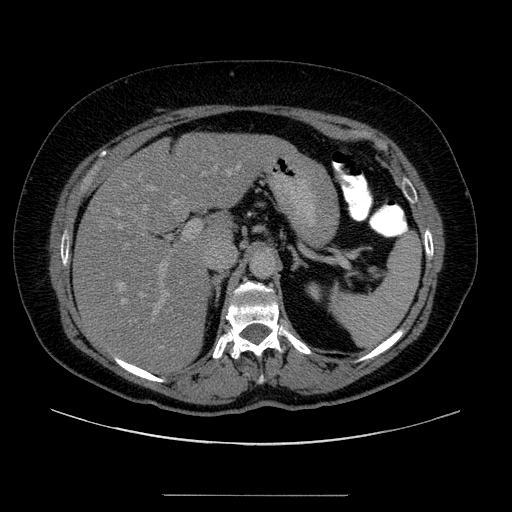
Picture 1: Contrast-enhanced CT (delayed phase), axial slice, soft-tissue window (W 400, L 90).
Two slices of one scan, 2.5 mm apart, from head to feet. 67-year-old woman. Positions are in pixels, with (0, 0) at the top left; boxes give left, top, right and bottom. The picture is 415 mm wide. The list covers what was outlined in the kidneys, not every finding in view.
Left kidney: 1.9 cm in long axis; <box>305 281 323 302</box>.
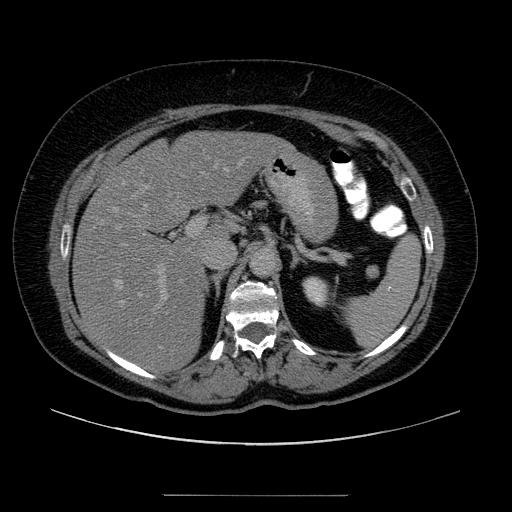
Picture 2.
The picture shows the left kidney, 2.9 × 2.2 cm; <box>302 276 329 306</box>.